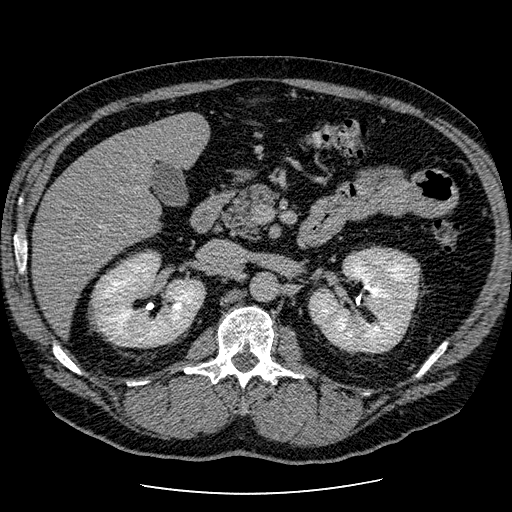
Axial slice of a delayed-phase CT, soft-tissue window.
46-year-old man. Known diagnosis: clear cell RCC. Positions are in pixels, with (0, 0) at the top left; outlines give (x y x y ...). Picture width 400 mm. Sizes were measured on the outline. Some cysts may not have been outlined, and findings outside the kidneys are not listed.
- Outer part of the cyst in the middle part of the right kidney: 15 × 4 mm; outline (90 306 93 310 93 323 92 324 88 317 88 312)
- Right kidney: 93 × 77 mm; outline (148 249 159 252 160 264 158 272 168 267 175 269 168 280 188 276 204 283 204 300 193 322 169 344 155 347 117 347 93 325 94 309 89 304 96 283 117 263 135 252)
- Left kidney: 96 mm in long axis; outline (376 246 410 254 420 266 418 297 406 330 396 346 380 353 352 353 330 344 310 316 308 302 312 291 326 283 330 276 343 276 342 264 351 252)